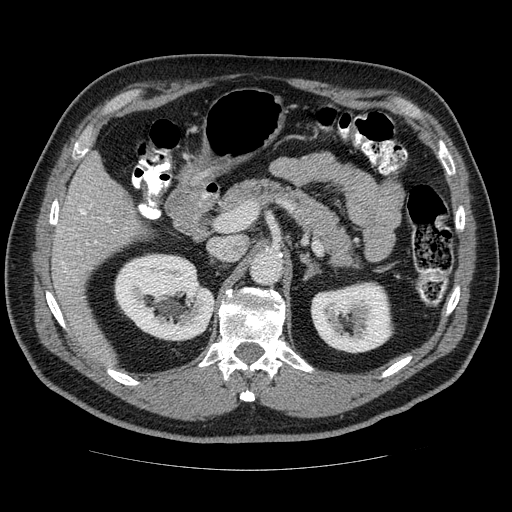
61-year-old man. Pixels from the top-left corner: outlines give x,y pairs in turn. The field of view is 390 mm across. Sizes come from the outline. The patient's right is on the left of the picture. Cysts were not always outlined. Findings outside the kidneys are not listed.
[{"finding": "right kidney", "details": "80 × 64 mm", "outline": "(152,253,175,255,189,260,196,269,200,285,210,289,214,298,211,317,205,331,190,339,173,341,160,339,137,327,123,313,115,297,115,279,123,264,133,258)"}, {"finding": "left kidney", "details": "67 × 57 mm", "outline": "(362,282,372,282,383,287,388,298,393,332,386,342,367,351,351,352,338,350,320,338,311,316,311,302,318,292)"}]
Axial slice of a contrast-enhanced CT (venous phase), soft-tissue window.